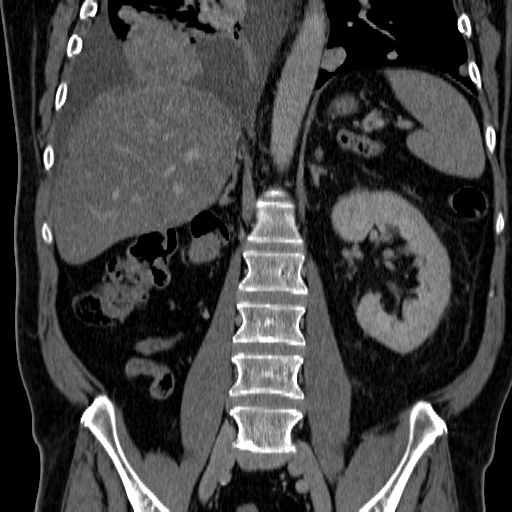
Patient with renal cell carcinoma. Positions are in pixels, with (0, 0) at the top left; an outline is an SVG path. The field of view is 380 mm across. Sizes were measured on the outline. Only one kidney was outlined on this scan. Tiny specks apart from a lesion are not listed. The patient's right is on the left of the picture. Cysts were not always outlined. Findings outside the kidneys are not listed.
- Left kidney (part 1 of 3): 1.6 cm in long axis; outline M387 248L395 251L396 257L391 260L394 268H388L383 260L382 253Z
- Left kidney (part 2 of 3): mean 110 HU; outline M354 189L391 191L399 194L421 213L448 253L451 292L448 304L433 333L404 355L365 333L357 320L356 307L364 294L377 291L381 294L386 311L401 317L402 301L416 295L411 292L418 284L415 276L418 270L412 265L413 256L398 252L405 240L398 236L399 229L392 223L385 224L386 236L393 235L392 241L376 244L367 237L358 243L362 253L361 257L354 252L352 243L345 241L336 233L331 220L332 207L339 197Z
- Left kidney (part 3 of 3): outline M387 283H393L396 286L398 289L399 294V301H397L390 290L388 286L386 284Z
Venous-phase CT, coronal reformat, soft-tissue window (W 450, L 110).